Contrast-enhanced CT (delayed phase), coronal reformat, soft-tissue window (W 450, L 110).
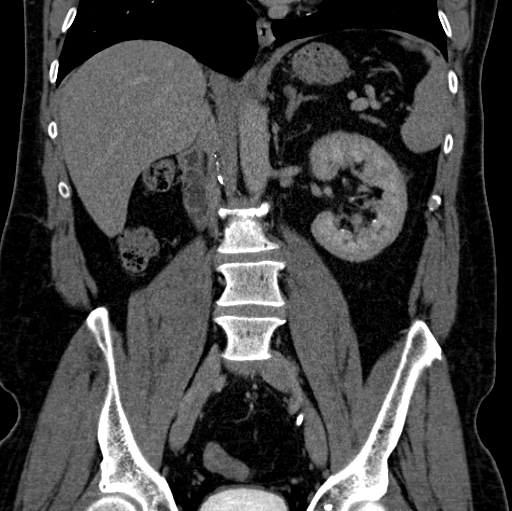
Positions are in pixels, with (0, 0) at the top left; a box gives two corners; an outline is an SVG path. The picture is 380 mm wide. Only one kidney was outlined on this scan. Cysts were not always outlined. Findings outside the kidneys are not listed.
- Left kidney (part 1 of 3): 11 mm in long axis; box x1=321 y1=185 x2=333 y2=197
- Left kidney (part 2 of 3): 6 mm in long axis; box x1=342 y1=178 x2=348 y2=184
- Left kidney (part 3 of 3): 99 × 73 mm; outline M339 130L350 134H358L376 141L390 154L405 177L407 205L399 232L390 244L374 257L362 261H351L335 256L319 245L311 232V223L318 213L327 209L338 215L341 206L342 211L349 216L361 211L364 219L368 222L376 217L374 212L370 209L360 208L359 206L364 203L363 198L358 197L352 202H349V198L366 194L368 199L374 197L379 199L381 190L372 187L370 191L357 192L361 182L357 176L351 173L348 167L339 170L337 175L325 181L316 178L311 173L309 152L314 141L328 133Z